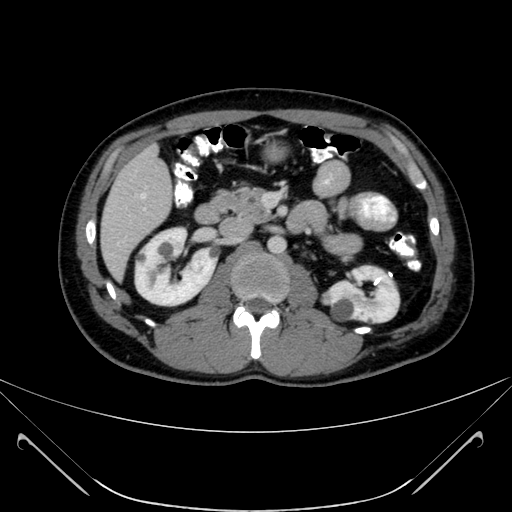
Picture 1: Axial slice of a contrast-enhanced CT (venous phase), soft-tissue window (W 360, L 60).
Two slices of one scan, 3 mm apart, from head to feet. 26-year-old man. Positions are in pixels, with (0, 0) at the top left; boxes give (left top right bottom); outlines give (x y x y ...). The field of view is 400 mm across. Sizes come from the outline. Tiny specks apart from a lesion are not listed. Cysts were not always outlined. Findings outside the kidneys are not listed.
The picture shows the edge of the mass in the upper pole of the right kidney, 14 × 13 mm; outline (165 241 171 244 173 248 172 254 166 258 158 254 157 250 158 245). The picture shows the right kidney, 69 × 59 mm; outline (182 227 187 232 187 243 190 239 193 241 189 243 186 255 181 255 171 262 173 268 178 265 181 269 193 252 209 247 209 256 217 257 217 261 209 281 195 297 174 306 157 305 144 299 136 291 133 280 135 260 141 263 145 261 145 253 138 252 159 231). The left kidney is seen (61 mm in long axis); outline (361 265 371 265 392 276 396 283 399 305 396 314 389 321 374 323 370 317 367 323 350 319 354 311 352 300 342 297 330 306 323 302 323 294 332 284 345 278 352 269).
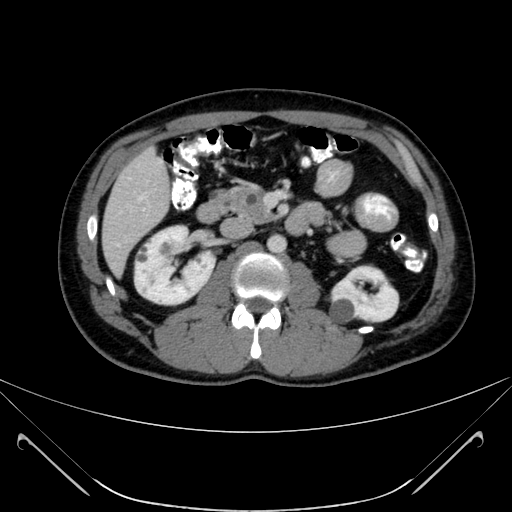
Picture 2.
The outer part of the mass in the upper pole of the right kidney is seen (10 × 9 mm); box (160 242 170 253). Right kidney: 68 mm in long axis; outline (182 225 197 242 181 253 180 265 175 275 180 276 180 270 187 260 203 250 209 250 215 256 214 267 204 286 190 299 176 305 157 304 136 292 133 283 133 262 135 259 146 261 147 248 142 244 157 230). The picture shows the left kidney, 54 mm in long axis; outline (362 265 371 265 388 277 396 289 399 300 396 311 390 318 380 322 368 323 354 318 355 306 350 299 342 297 331 302 332 288 351 269).